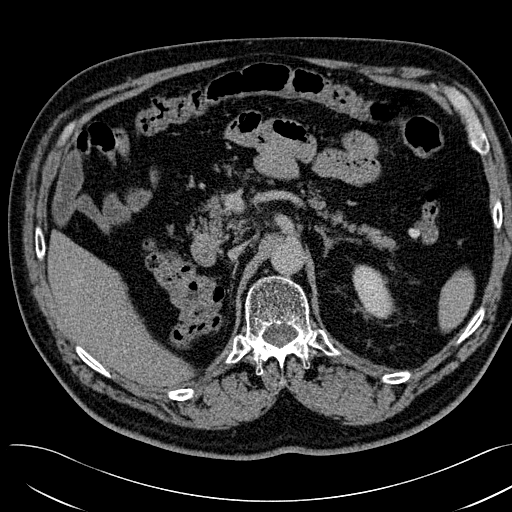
Contrast-enhanced CT (delayed phase), axial slice, soft-tissue window (W 350, L 50).
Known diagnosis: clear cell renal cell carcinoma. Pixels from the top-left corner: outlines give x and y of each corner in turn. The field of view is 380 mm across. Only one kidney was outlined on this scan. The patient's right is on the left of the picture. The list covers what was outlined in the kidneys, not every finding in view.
The picture shows the left kidney, 44 × 24 mm; <outline>360 265 368 266 379 271 385 279 385 286 392 298 394 307 394 311 386 317 377 317 367 313 364 309 353 281 354 270 357 266</outline>.